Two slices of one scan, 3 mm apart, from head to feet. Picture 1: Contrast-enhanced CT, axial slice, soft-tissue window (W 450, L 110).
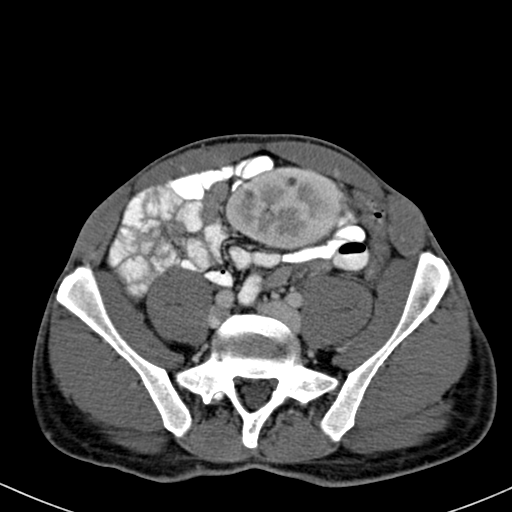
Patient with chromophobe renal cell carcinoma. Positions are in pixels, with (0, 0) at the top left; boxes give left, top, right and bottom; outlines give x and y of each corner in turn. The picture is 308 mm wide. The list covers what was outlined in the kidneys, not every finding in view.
- Cyst in the kidney: 7 × 5 mm; <box>244 191 253 198</box>
- Left kidney: 72 × 50 mm, averaging 150 HU; <outline>279 167 309 169 332 179 343 193 343 205 336 218 331 232 326 237 296 248 279 248 255 241 232 228 226 215 228 199 234 189 260 174</outline>
- Cyst in the left kidney (no. 1): 6 × 5 mm; <box>288 177 296 185</box>
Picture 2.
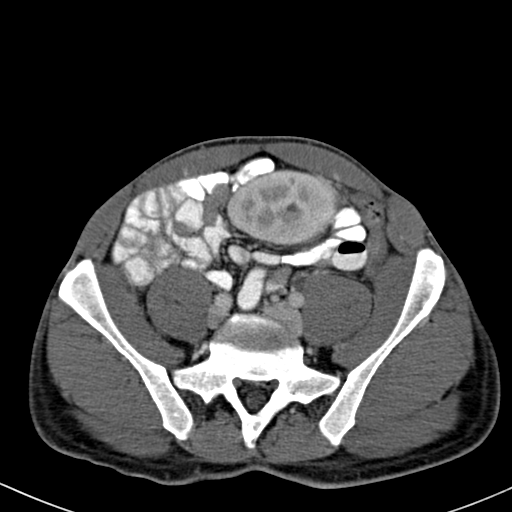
- Left kidney: 68 mm in long axis, mean 155 HU; <outline>279 169 291 169 326 179 337 192 337 197 326 230 306 242 279 244 254 238 233 226 229 220 227 208 234 192 254 179</outline>
- Cyst in the left kidney (no. 2): 7 mm in long axis; <box>287 203 297 211</box>